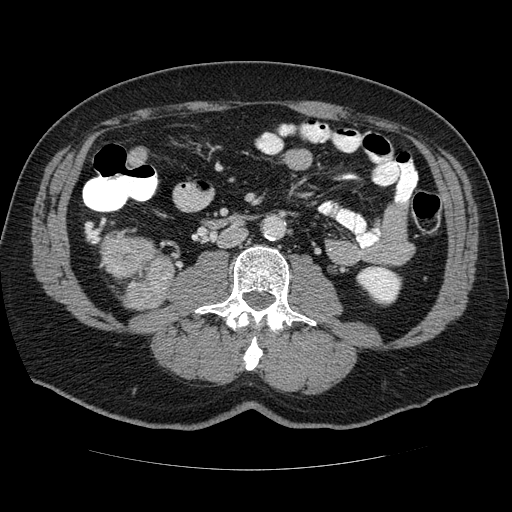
TECHNIQUE: Axial slice of a venous-phase CT, soft-tissue window.
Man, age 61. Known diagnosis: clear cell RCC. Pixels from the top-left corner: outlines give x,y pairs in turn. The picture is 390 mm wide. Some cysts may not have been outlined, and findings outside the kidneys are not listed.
FINDINGS:
1. The picture shows a tumor in the right kidney, 69 × 48 mm; outline (123,230,126,235,147,238,172,262,173,277,160,306,138,310,123,306,119,296,132,279,117,280,100,266,99,244,106,233).
2. Left kidney: 36 mm in long axis; outline (368,267,380,267,397,274,401,278,401,286,395,301,388,304,381,304,372,300,357,282,356,277,358,273).